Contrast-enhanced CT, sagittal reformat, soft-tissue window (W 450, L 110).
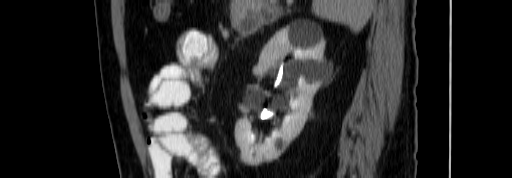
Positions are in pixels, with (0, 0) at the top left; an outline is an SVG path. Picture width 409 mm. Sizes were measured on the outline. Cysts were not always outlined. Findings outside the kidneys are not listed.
FINDINGS:
1. The picture shows the left kidney, outline M286 25L289 43L302 50H311L324 38V58H297L287 66L295 74L301 75L306 83L314 84L317 81L321 85L315 94L310 115L302 130L288 145L283 137L275 138V149L284 151L273 161H264L257 165L245 164L241 161L234 136L236 122L241 116L255 114L253 107L256 85L273 94L283 92L273 86L272 78L267 75L259 80L254 76L252 70L260 50L272 34Z.
2. Left renal mass: 29 mm in long axis, averaging 15 HU; outline M297 19H306L315 22L322 31L321 39L311 49H303L292 45L288 39V27L290 22Z.
3. A cyst or adjoining cysts in the left kidney is seen (36 × 20 mm, about 20 HU); outline M296 59H323L331 63V76L327 83H320L317 81L314 83H306L301 75L295 74L293 69L288 66Z.